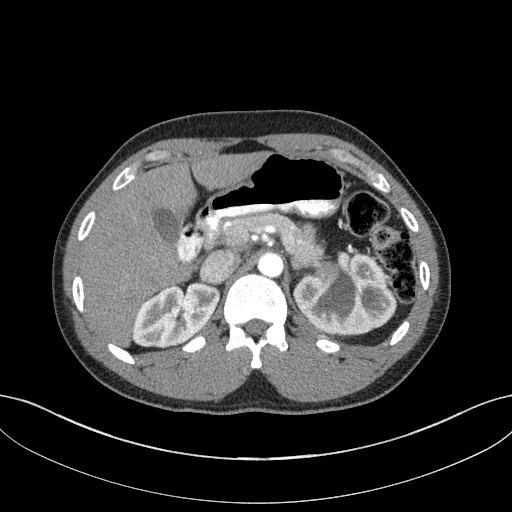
Picture 1: Axial slice of a contrast-enhanced CT (arterial phase), soft-tissue window (W 400, L 40).
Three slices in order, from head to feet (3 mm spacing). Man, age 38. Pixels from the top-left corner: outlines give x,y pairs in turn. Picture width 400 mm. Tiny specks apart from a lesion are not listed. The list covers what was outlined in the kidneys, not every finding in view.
Right kidney: 77 × 43 mm; outline (200,283,214,287,218,291,219,299,209,318,185,341,166,347,146,347,133,340,133,325,141,305,162,290,176,286,184,292,189,285). Edge of the left renal mass: 20 × 18 mm; outline (322,261,332,261,337,263,339,274,333,281,325,282,315,274,315,267,318,263). Left kidney: 81 × 66 mm; outline (355,253,370,255,386,274,387,285,396,300,393,316,367,332,350,335,327,333,310,323,301,312,294,297,295,287,301,278,314,274,323,281,331,283,339,274,338,263).
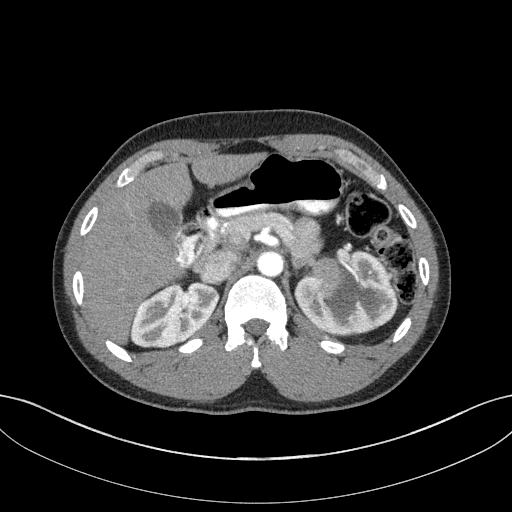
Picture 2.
The picture shows the right kidney, 77 mm in long axis; outline (193,283,202,283,216,290,218,300,205,323,187,339,166,347,143,347,133,343,133,322,143,301,173,285,179,285,184,291). The picture shows the outer part of the left renal mass, 33 × 25 mm; outline (323,256,334,258,347,275,344,283,329,297,325,297,319,289,318,281,312,272,312,266,314,262). The left kidney is seen (81 × 67 mm); outline (356,251,371,253,391,277,397,303,393,316,371,330,348,335,329,333,318,327,303,313,296,299,295,290,301,278,312,274,318,281,321,294,326,298,332,296,333,304,343,306,350,300,351,289,344,283,347,275,337,260).
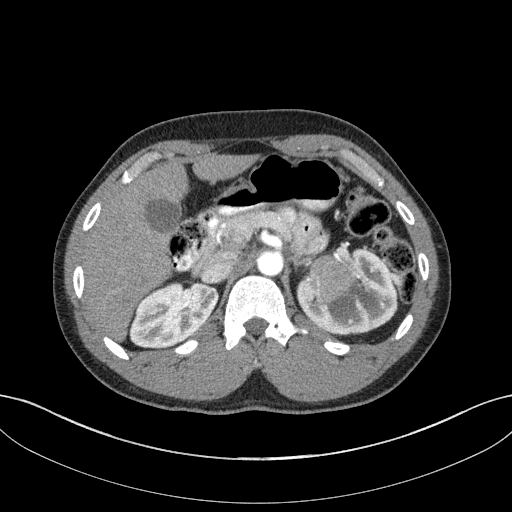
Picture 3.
Right kidney: 77 × 44 mm; outline (175,283,184,289,199,283,216,289,218,299,204,323,183,340,167,347,143,347,131,340,130,331,137,307,141,300,156,290). Left renal mass: 39 mm in long axis, about 85 HU; outline (323,254,330,254,338,259,344,258,350,260,356,272,354,282,348,294,327,302,319,299,317,292,310,285,309,276,310,267,314,260). The left kidney is seen; outline (358,249,373,252,394,276,397,304,392,318,368,331,349,334,329,332,312,322,301,309,297,291,301,279,308,275,309,285,321,301,336,300,342,305,347,299,340,298,348,294,357,271,351,260,338,258,334,253,344,255).
Tissue diagnosis of the left renal mass: chromophobe renal cell carcinoma.